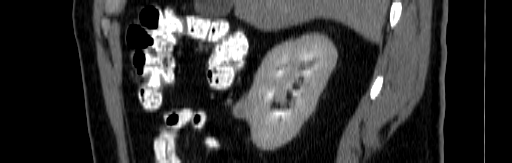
Delayed-phase CT, sagittal reformat, soft-tissue window (W 450, L 110).
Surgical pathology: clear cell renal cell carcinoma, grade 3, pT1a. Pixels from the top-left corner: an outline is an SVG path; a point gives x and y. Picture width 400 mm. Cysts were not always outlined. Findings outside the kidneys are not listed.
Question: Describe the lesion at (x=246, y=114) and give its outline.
Answer: Right renal mass, 20 × 17 mm, about 95 HU; outline M247 96L253 99L255 103V110L252 117H236L232 115L233 106L238 99Z.
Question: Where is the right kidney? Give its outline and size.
Answer: Outline M306 32H322L335 45L338 56L315 110L297 136L283 146L260 149L251 140L247 119L256 110L255 103L247 93L254 74L267 51L279 42L299 38Z, 104 mm in long axis, averaging 135 HU.